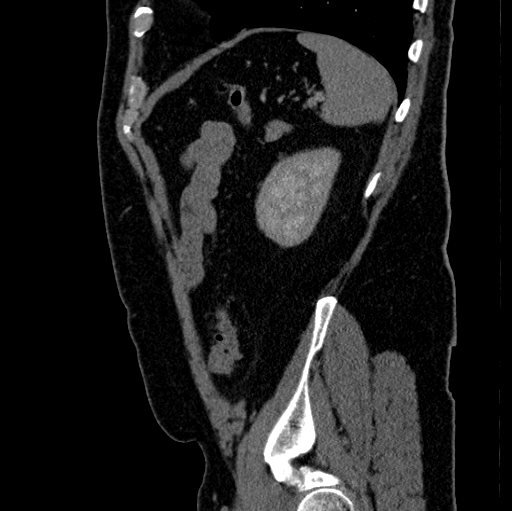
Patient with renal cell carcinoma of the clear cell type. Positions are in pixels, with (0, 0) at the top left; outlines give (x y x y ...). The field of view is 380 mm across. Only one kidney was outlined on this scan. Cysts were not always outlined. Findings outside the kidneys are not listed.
The picture shows the left kidney, 8.3 × 5.0 cm; outline (305 150 337 150 341 161 326 203 311 234 300 243 286 247 266 236 258 225 255 205 261 184 282 157).
Delayed-phase CT, sagittal reformat, soft-tissue window (W 450, L 110).